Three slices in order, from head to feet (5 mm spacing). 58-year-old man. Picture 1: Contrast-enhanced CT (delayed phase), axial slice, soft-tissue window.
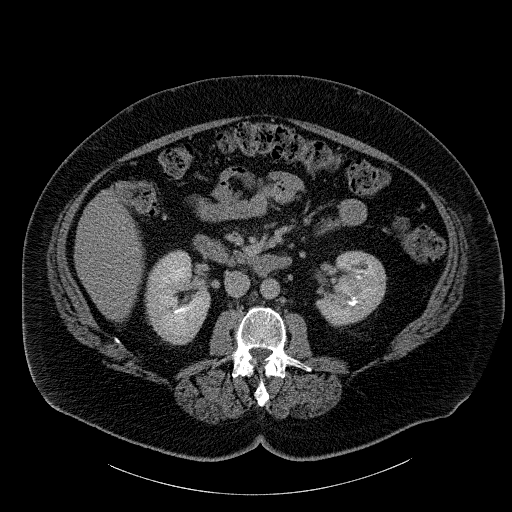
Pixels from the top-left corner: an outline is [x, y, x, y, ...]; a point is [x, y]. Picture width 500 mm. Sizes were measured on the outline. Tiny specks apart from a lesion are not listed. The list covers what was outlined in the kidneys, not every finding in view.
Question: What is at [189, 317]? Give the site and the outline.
Answer: Right kidney, 93 mm in long axis; outline [173, 250, 183, 250, 188, 254, 192, 264, 196, 265, 206, 281, 210, 294, 210, 306, 200, 328, 185, 344, 173, 344, 161, 339, 148, 322, 144, 301, 148, 272, 160, 257].
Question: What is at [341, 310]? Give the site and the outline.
Answer: Left kidney, 80 × 62 mm; outline [361, 250, 382, 264, 386, 278, 385, 292, 381, 302, 364, 319, 343, 326, 333, 326, 315, 304, 321, 297, 317, 291, 321, 285, 319, 280, 330, 265, 334, 265, 340, 254].
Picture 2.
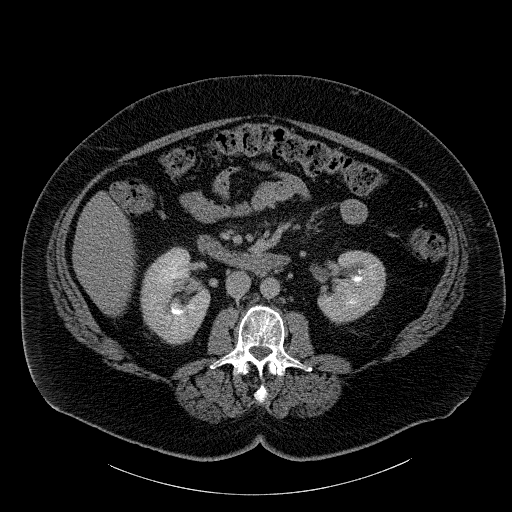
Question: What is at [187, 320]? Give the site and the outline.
Answer: Right kidney, 96 mm in long axis; outline [178, 246, 186, 248, 191, 261, 198, 264, 199, 268, 191, 271, 190, 275, 201, 280, 210, 293, 210, 300, 200, 326, 192, 339, 183, 343, 173, 344, 166, 342, 144, 324, 140, 297, 144, 272, 149, 264, 171, 247].
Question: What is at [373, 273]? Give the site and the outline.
Answer: Left kidney, 78 mm in long axis; outline [347, 250, 369, 252, 382, 261, 385, 269, 385, 285, 382, 296, 362, 316, 347, 322, 331, 321, 317, 303, 322, 284, 319, 280, 331, 262, 336, 261, 340, 254].
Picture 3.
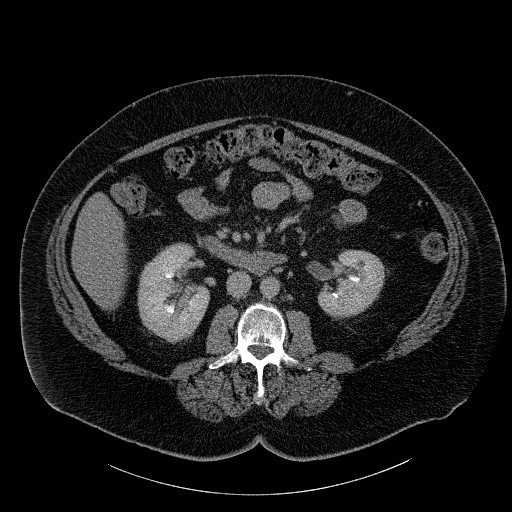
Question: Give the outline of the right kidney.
Answer: Outline [185, 243, 193, 247, 199, 265, 189, 270, 185, 278, 204, 284, 210, 298, 193, 335, 187, 339, 168, 342, 150, 332, 141, 320, 138, 308, 139, 277, 145, 264, 161, 249, 171, 244], 99 × 72 mm.
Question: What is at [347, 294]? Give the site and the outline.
Answer: Left kidney, 75 mm in long axis; outline [343, 250, 364, 250, 375, 254, 381, 261, 385, 275, 378, 299, 354, 316, 334, 319, 317, 301, 324, 283, 319, 279, 325, 268, 331, 267, 332, 261, 337, 260, 338, 254].